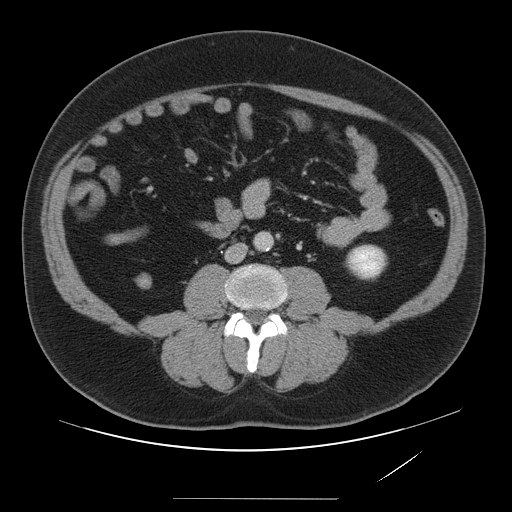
Contrast-enhanced CT, axial slice, soft-tissue window.
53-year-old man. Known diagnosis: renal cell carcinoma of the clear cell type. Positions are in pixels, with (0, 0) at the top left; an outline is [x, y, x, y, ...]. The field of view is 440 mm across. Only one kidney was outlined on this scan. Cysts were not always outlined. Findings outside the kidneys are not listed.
- Left kidney: 37 × 31 mm; outline [361, 244, 372, 244, 384, 250, 387, 256, 387, 263, 379, 277, 373, 279, 361, 279, 355, 277, 348, 270, 345, 265, 345, 260, 347, 252, 353, 247]